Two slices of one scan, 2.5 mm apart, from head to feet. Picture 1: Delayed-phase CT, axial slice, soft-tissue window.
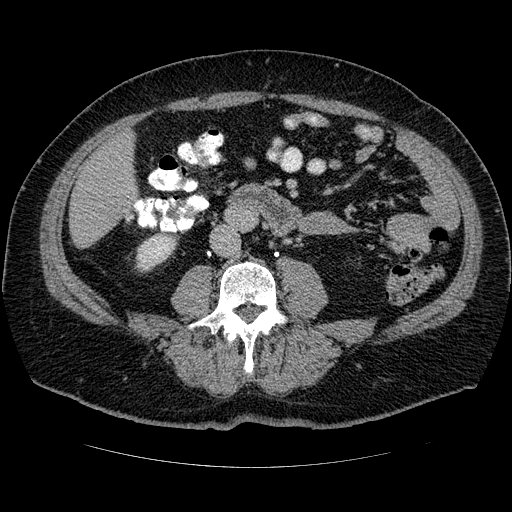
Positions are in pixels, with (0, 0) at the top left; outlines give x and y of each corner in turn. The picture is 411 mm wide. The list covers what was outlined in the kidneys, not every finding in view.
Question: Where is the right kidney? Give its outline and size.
Answer: <outline>154 234 173 235 176 236 177 240 177 246 173 254 164 263 156 266 149 272 139 273 134 267 136 248 142 240</outline>, 43 × 25 mm.
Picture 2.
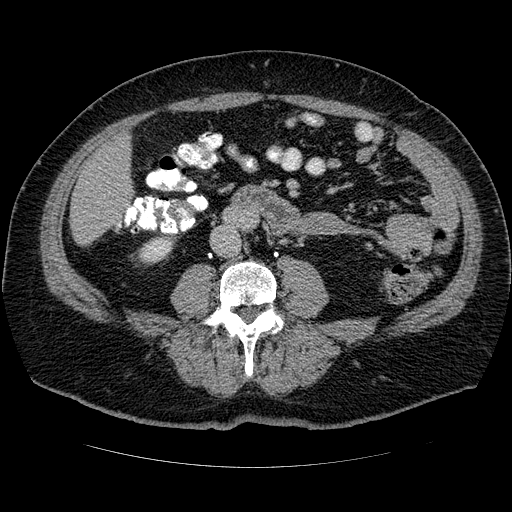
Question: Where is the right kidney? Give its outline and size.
Answer: <outline>157 236 163 236 168 237 174 241 174 244 173 247 168 256 157 263 147 265 140 262 138 258 138 249 143 243 151 238</outline>, 33 × 20 mm.